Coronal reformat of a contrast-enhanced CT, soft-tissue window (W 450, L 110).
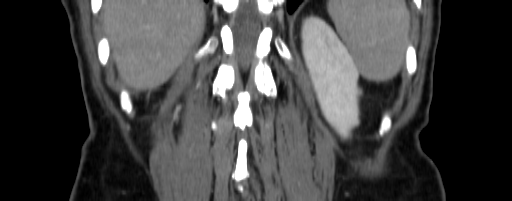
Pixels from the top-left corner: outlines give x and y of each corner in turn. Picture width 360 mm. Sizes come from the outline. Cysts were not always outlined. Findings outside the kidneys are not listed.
- Left kidney: 88 × 33 mm; <outline>307 17 319 17 332 27 356 68 359 91 357 123 346 136 339 134 326 119 305 61 302 29</outline>